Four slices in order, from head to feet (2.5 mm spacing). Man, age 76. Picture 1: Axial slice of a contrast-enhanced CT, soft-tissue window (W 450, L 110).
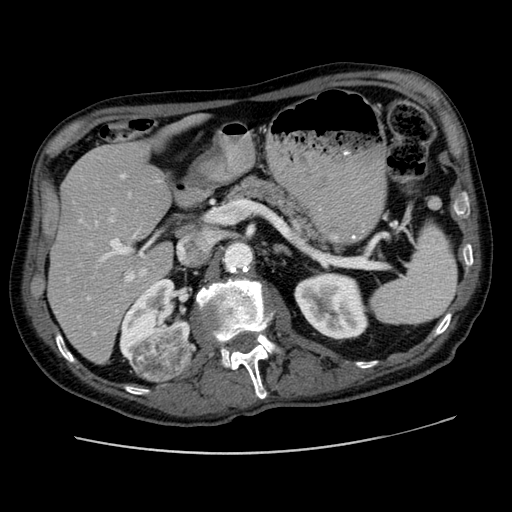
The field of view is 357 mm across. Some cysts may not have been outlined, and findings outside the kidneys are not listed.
The right kidney is seen. Tumor in the middle part of the right kidney: 46 × 37 mm, averaging 130 HU. The picture shows the left kidney, 57 × 44 mm.
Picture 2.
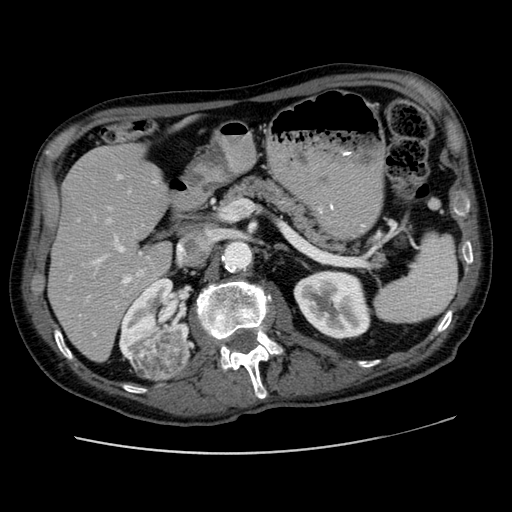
The picture shows the right kidney. Tumor in the middle part of the right kidney: 44 × 37 mm, about 135 HU. The left kidney is seen (59 mm in long axis).
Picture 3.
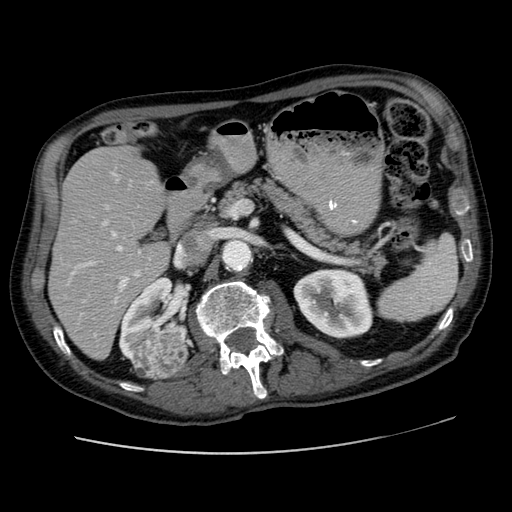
The picture shows the right kidney. A tumor in the middle part of the right kidney is seen (43 × 36 mm, about 145 HU). The picture shows the left kidney, 60 × 47 mm.
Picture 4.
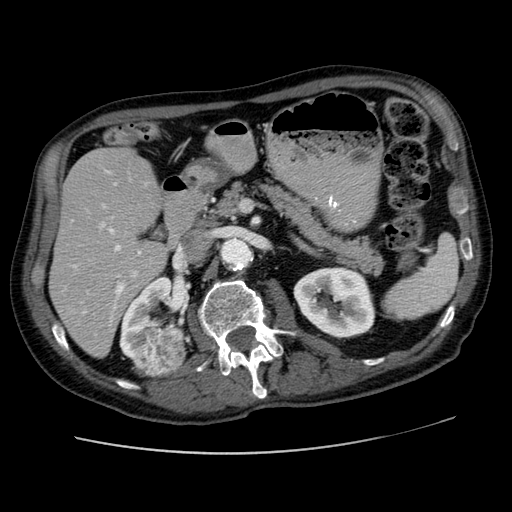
Right kidney. The picture shows a tumor in the middle part of the right kidney, 40 × 34 mm, averaging 160 HU. Left kidney: 61 × 48 mm.
Pathology of the tumor in the middle part of the right kidney: clear cell RCC.